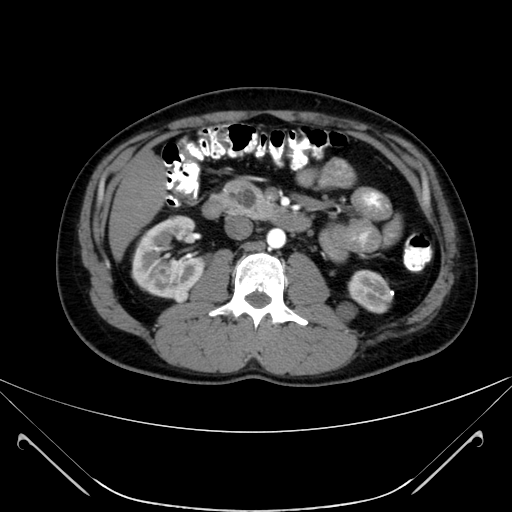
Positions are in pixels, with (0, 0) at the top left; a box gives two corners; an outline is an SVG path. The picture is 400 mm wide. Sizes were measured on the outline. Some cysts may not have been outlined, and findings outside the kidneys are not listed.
Right kidney: 6.8 × 5.6 cm; outline M175 215H182L194 222L199 238L190 244L173 237L170 251L178 259L184 253L179 252L182 249L193 247V251L203 256L204 269L188 293L184 287L178 285L172 291L173 299L164 298L141 289L134 281L133 254L147 229L169 217L172 219Z. The picture shows a cyst in the middle part of the right kidney, 0.9 cm in long axis; box x1=203 y1=253 x2=212 y2=263. Cyst in the lower pole of the left kidney: 1.7 cm in long axis; outline M346 301L352 303L357 310L354 317L346 322L338 317L336 310L340 303Z. The left kidney is seen (3.9 cm in long axis); outline M356 271H371L387 281L394 294L385 311L379 313L370 311L349 296V280Z.
Arterial-phase CT, axial slice, soft-tissue window (W 350, L 50), mean of 3 thin slices.